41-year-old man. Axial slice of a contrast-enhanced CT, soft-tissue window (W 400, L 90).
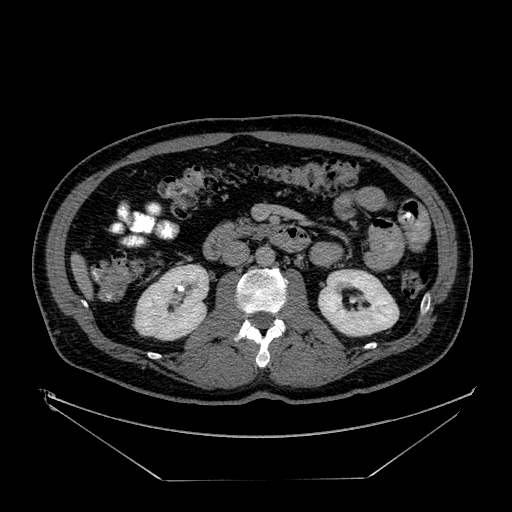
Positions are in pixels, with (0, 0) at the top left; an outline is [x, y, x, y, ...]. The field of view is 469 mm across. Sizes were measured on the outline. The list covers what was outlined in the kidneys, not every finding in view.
- Right kidney: 8.5 × 5.7 cm; outline [192, 264, 205, 269, 209, 280, 208, 291, 203, 300, 206, 313, 196, 328, 185, 336, 169, 341, 143, 336, 135, 330, 133, 324, 135, 308, 138, 298, 147, 287, 176, 266]
- Left kidney: 7.7 cm in long axis; outline [341, 269, 361, 269, 372, 274, 390, 292, 398, 307, 399, 316, 395, 323, 368, 336, 348, 336, 339, 332, 324, 318, 318, 305, 319, 292, 328, 275]